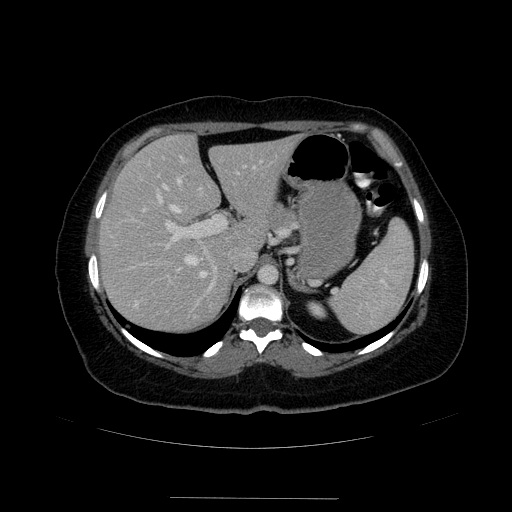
Picture 1: Contrast-enhanced CT, axial slice, soft-tissue window (W 450, L 110).
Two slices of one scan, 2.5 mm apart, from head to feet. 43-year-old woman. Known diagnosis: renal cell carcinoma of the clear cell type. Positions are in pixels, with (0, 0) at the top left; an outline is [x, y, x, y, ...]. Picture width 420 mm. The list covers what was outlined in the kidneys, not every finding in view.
FINDINGS: Left kidney: 2.0 × 1.3 cm, mean 125 HU; outline [313, 300, 321, 303, 325, 307, 326, 311, 325, 318, 321, 319, 316, 318, 310, 314, 306, 308, 306, 302].
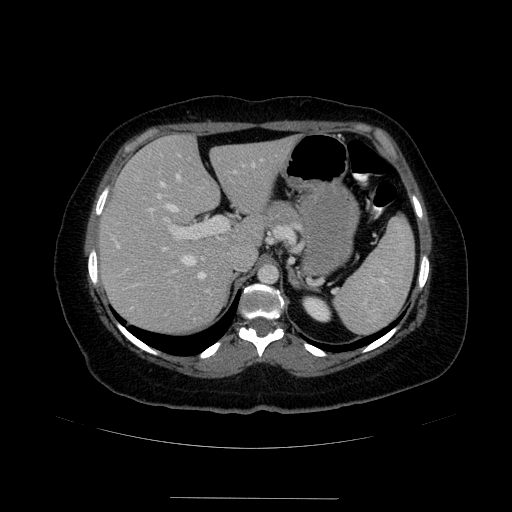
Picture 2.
FINDINGS: The picture shows the left kidney, 3.0 cm in long axis, about 185 HU; outline [306, 295, 314, 295, 324, 299, 331, 311, 330, 320, 322, 322, 315, 320, 307, 314, 302, 303, 303, 296].